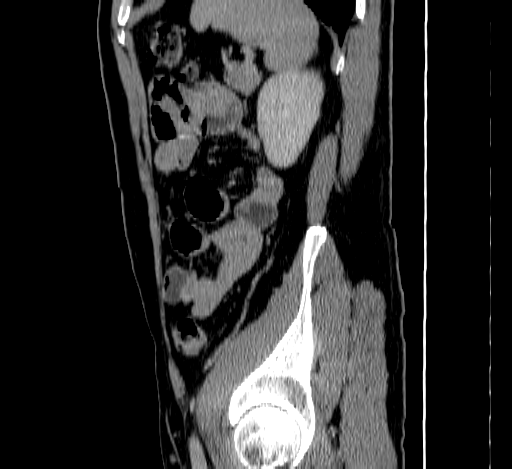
Sagittal reformat of a contrast-enhanced CT (delayed phase), soft-tissue window (W 300, L 70).
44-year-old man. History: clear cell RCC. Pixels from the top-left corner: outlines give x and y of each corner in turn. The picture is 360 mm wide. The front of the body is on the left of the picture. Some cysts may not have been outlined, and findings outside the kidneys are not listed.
The picture shows the left kidney, 7.3 × 4.5 cm, averaging 110 HU; <outline>286 71 314 71 321 79 323 90 318 119 297 159 288 166 275 166 267 158 257 126 257 100 260 89 272 75</outline>.